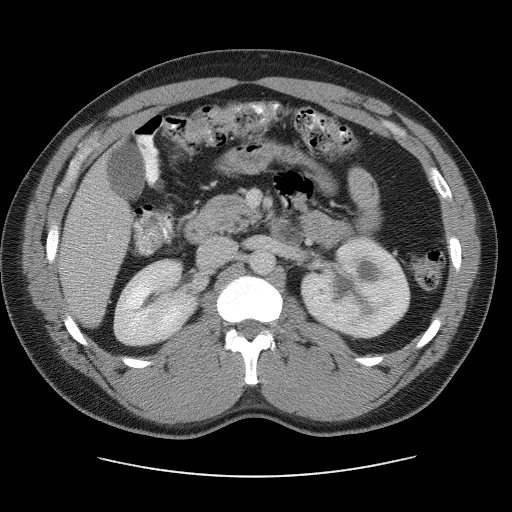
Axial slice of a contrast-enhanced CT, soft-tissue window (W 400, L 40).
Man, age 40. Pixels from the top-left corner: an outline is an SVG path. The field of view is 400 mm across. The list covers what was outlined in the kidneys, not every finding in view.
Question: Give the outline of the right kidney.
Answer: Outline M161 258L180 260L183 274L199 288L194 311L178 331L165 339L144 345H129L119 340L113 328L114 312L127 281L142 267Z, 7.9 cm in long axis.
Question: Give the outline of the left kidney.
Answer: Outline M354 237L371 238L392 252L409 288V298L396 316L367 337H353L319 322L308 313L301 295V278L307 267L322 259H332L335 249Z, 8.6 × 7.9 cm.